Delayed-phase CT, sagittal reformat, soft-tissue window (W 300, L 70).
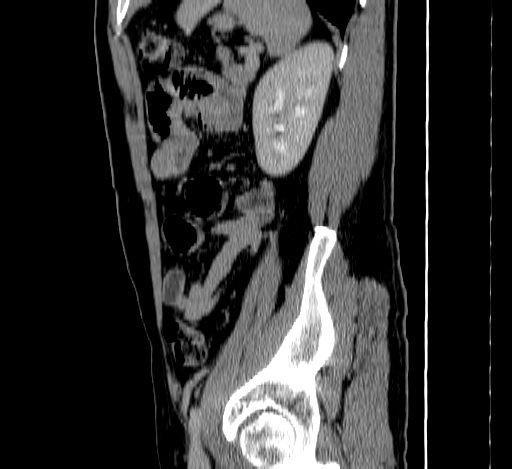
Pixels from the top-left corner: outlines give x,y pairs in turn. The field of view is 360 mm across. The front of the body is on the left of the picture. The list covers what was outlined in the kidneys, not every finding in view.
[{"finding": "left kidney", "details": "10.3 cm in long axis, mean 110 HU", "outline": "(314,39,321,39,332,46,333,58,320,119,300,162,284,176,272,177,263,173,256,159,252,111,256,86,259,78,280,57)"}]